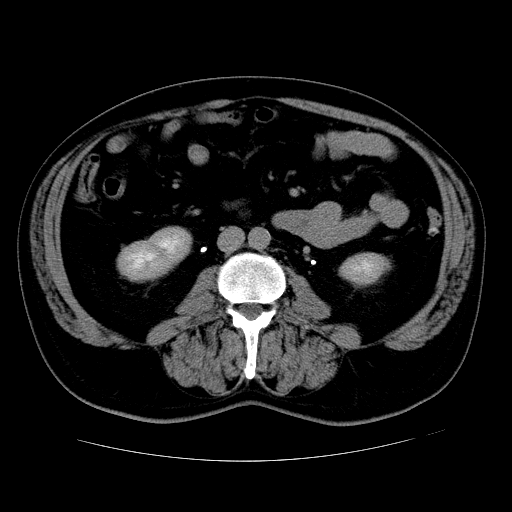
Picture 1: Axial slice of a contrast-enhanced CT (delayed phase), soft-tissue window (W 300, L 70).
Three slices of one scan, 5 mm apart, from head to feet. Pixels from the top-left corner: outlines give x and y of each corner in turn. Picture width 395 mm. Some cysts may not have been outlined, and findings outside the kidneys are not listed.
The picture shows the right kidney, 63 × 35 mm; <outline>178 226 190 231 192 237 190 252 167 274 156 280 130 281 120 274 116 261 123 246 147 237 162 227</outline>. The picture shows the left kidney, 43 × 27 mm; <outline>373 252 390 259 391 269 379 282 366 287 356 288 338 275 338 267 341 262 357 253</outline>.
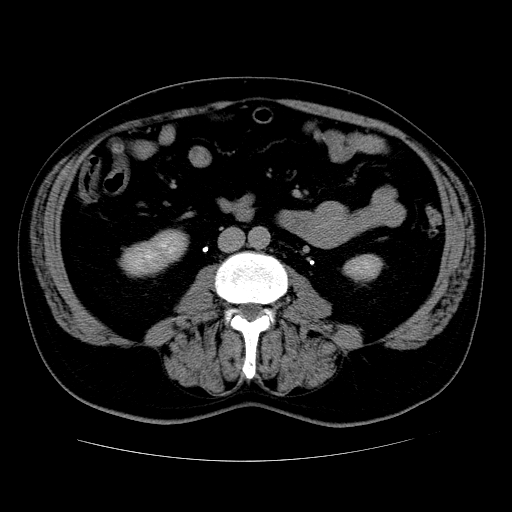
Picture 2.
The picture shows the right kidney, 59 × 30 mm, averaging 90 HU; <outline>179 228 189 235 187 249 181 259 154 276 130 277 124 274 119 264 123 248 148 240 160 230</outline>. Left kidney: 34 × 23 mm, averaging 85 HU; <outline>362 254 376 255 384 264 374 279 361 284 342 273 342 265 351 258</outline>.
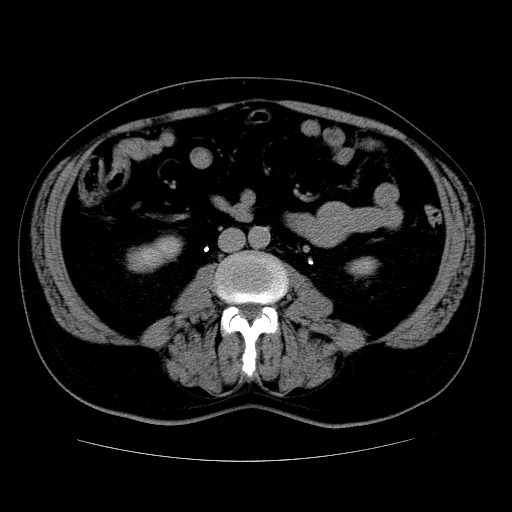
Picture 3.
The right kidney is seen (48 × 22 mm, mean 70 HU); <outline>165 234 175 234 181 237 183 245 174 260 147 272 136 272 127 268 126 255 129 249 151 243</outline>. The left kidney is seen (26 mm in long axis, about 60 HU); <outline>362 257 371 257 379 263 374 273 366 276 355 277 347 272 346 268 347 263</outline>.